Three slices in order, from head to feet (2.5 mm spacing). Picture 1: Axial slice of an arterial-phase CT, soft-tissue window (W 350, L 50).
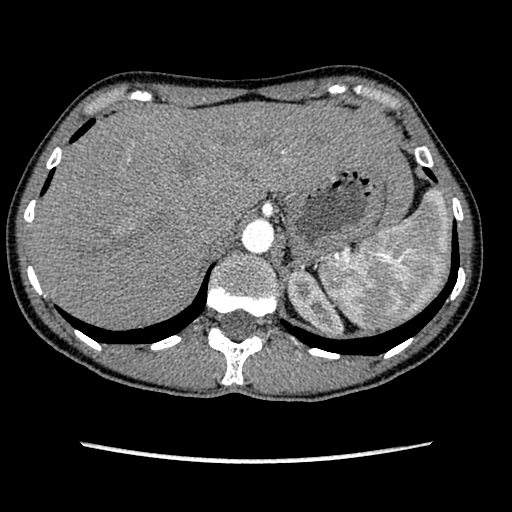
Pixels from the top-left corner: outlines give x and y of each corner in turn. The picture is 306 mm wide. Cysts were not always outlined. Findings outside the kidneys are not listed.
The picture shows the left kidney, mean 100 HU; <outline>305 271 314 277 343 325 339 336 322 333 299 315 287 290 291 272</outline>.
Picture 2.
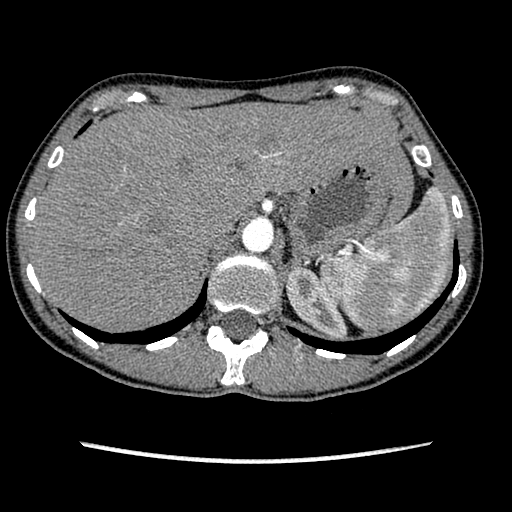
Left kidney: about 100 HU; <outline>294 268 306 268 318 278 343 319 345 333 343 338 331 338 296 313 286 288 289 275</outline>.
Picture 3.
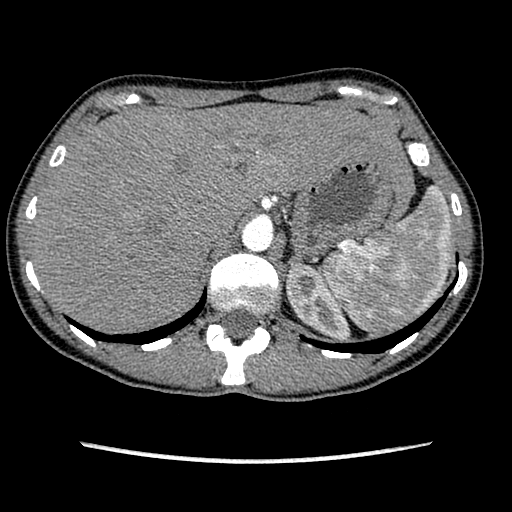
The picture shows the left kidney, mean 95 HU; <outline>303 263 320 273 348 324 348 338 343 340 331 338 304 323 297 316 287 298 287 277 292 266</outline>.